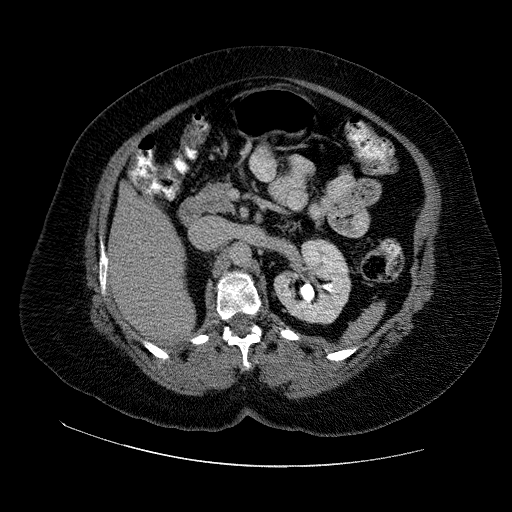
Picture 1: Contrast-enhanced CT (delayed phase), axial slice, soft-tissue window (W 400, L 90).
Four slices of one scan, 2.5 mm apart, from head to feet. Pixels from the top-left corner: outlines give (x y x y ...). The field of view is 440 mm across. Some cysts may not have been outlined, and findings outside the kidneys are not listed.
[{"finding": "left kidney", "details": "7.6 cm in long axis", "outline": "(313 237 328 240 338 247 345 258 351 281 346 305 339 316 326 324 308 323 289 314 280 302 273 285 278 273 290 269 289 259 296 248 299 250 301 244)"}]
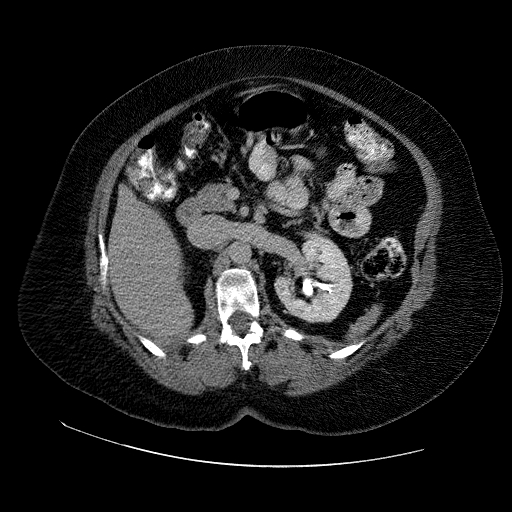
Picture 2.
[{"finding": "left kidney", "details": "8.2 × 6.8 cm", "outline": "(316 230 332 240 343 253 350 269 352 288 349 298 339 314 329 322 307 322 289 314 275 291 275 279 284 271 294 246 300 250 304 241 300 234 302 231)"}]
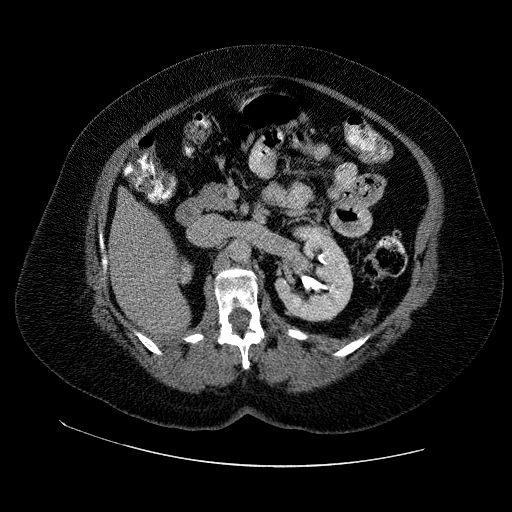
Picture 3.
[{"finding": "right kidney", "details": "2.3 × 1.2 cm, about 105 HU", "outline": "(184 258 188 260 189 263 192 265 192 272 191 277 188 283 183 284 181 283 178 275 180 273 182 260)"}, {"finding": "left kidney", "details": "8.6 cm in long axis", "outline": "(300 225 317 226 328 230 350 266 353 281 350 298 344 309 330 320 310 321 292 316 278 297 275 288 278 276 283 276 283 268 292 243 299 244 302 250 303 243 292 232)"}]
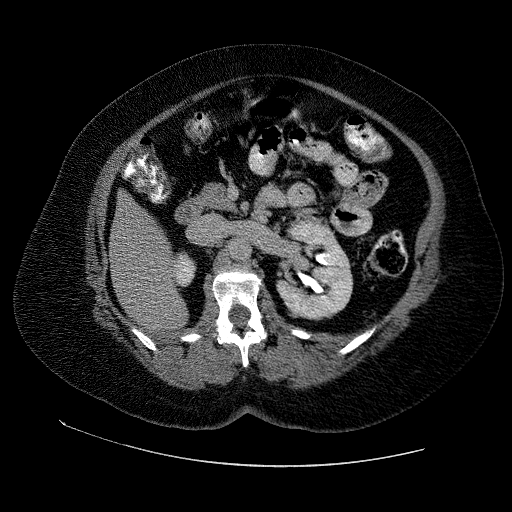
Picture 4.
[{"finding": "right kidney", "details": "3.1 × 2.1 cm, about 135 HU", "outline": "(181 251 186 251 189 257 192 258 195 261 194 277 190 284 185 286 180 286 176 284 174 279 172 276 171 269 176 253)"}, {"finding": "left kidney", "details": "9.1 × 6.6 cm", "outline": "(310 216 332 230 346 254 353 282 346 306 331 317 318 319 292 314 280 297 276 285 278 279 284 278 282 273 290 248 286 230 294 219)"}]